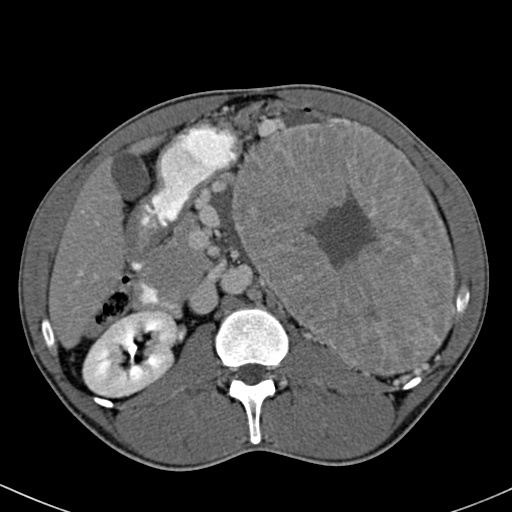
Picture 1: Axial slice of a contrast-enhanced CT, soft-tissue window.
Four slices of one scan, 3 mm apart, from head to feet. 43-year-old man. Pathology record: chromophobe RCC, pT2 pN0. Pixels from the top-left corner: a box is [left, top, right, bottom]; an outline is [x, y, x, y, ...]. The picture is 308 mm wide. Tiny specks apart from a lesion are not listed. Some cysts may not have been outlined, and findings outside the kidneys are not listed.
- Right kidney: 67 mm in long axis; outline [144, 310, 161, 310, 171, 315, 177, 328, 176, 341, 172, 349, 175, 360, 161, 378, 139, 392, 120, 398, 103, 397, 87, 388, 82, 378, 83, 360, 91, 344, 110, 324, 128, 314]
- Region outlined for the tumor in the left kidney: outline [335, 118, 354, 123, 364, 133, 359, 157, 364, 159, 363, 165, 368, 166, 368, 172, 360, 180, 369, 184, 370, 191, 374, 191, 373, 189, 380, 184, 391, 184, 399, 192, 428, 193, 449, 240, 456, 283, 449, 331, 432, 357, 407, 372, 389, 375, 365, 373, 350, 368, 327, 345, 318, 342, 287, 312, 276, 295, 265, 286, 245, 252, 232, 217, 233, 187, 239, 167, 249, 146, 262, 137, 285, 127, 304, 123, 325, 122]
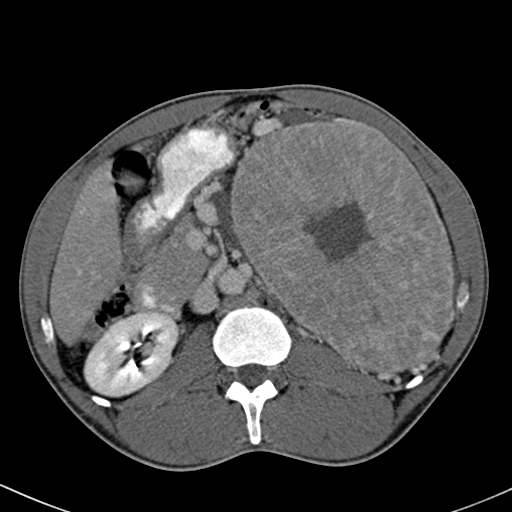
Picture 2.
- Right kidney: 66 × 43 mm; outline [156, 312, 170, 315, 175, 320, 178, 339, 172, 350, 172, 362, 156, 379, 135, 392, 120, 397, 107, 397, 95, 392, 87, 384, 83, 377, 83, 366, 88, 351, 116, 320, 136, 313]
- Region outlined for the tumor in the left kidney: outline [336, 118, 352, 121, 363, 125, 369, 135, 363, 142, 363, 153, 360, 157, 364, 158, 366, 166, 375, 171, 374, 176, 369, 169, 368, 175, 364, 179, 369, 187, 374, 187, 377, 191, 385, 184, 389, 186, 392, 183, 400, 191, 428, 194, 448, 238, 454, 274, 450, 327, 428, 362, 410, 369, 387, 373, 369, 372, 345, 363, 331, 346, 300, 326, 268, 292, 233, 230, 231, 214, 233, 177, 245, 149, 254, 140, 278, 128, 299, 123, 332, 121]
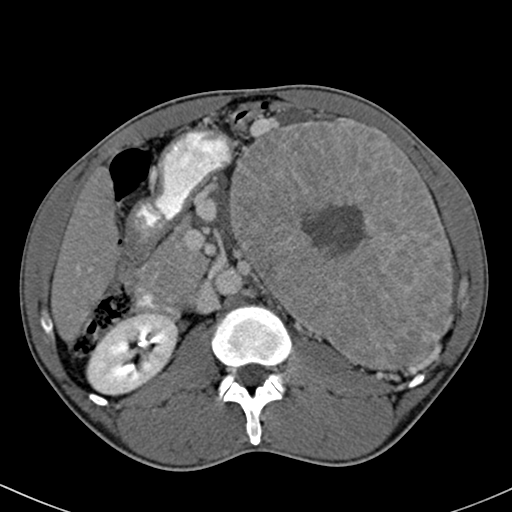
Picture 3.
- Right kidney: 64 × 40 mm; outline [143, 313, 166, 315, 176, 323, 178, 337, 170, 360, 147, 383, 129, 393, 111, 395, 97, 392, 88, 382, 86, 366, 91, 351, 108, 329, 120, 319]
- Region outlined for the tumor in the left kidney (part 1 of 2): outline [339, 118, 362, 125, 366, 130, 374, 132, 362, 151, 370, 168, 365, 183, 376, 191, 404, 186, 410, 190, 416, 189, 428, 192, 449, 244, 453, 266, 453, 300, 449, 327, 425, 362, 394, 370, 370, 369, 351, 363, 328, 340, 309, 333, 300, 326, 270, 293, 251, 263, 244, 256, 234, 236, 229, 204, 229, 189, 238, 158, 257, 137, 274, 128, 293, 123, 333, 121]
- Region outlined for the tumor in the left kidney (part 2 of 2): box [373, 173, 377, 178]
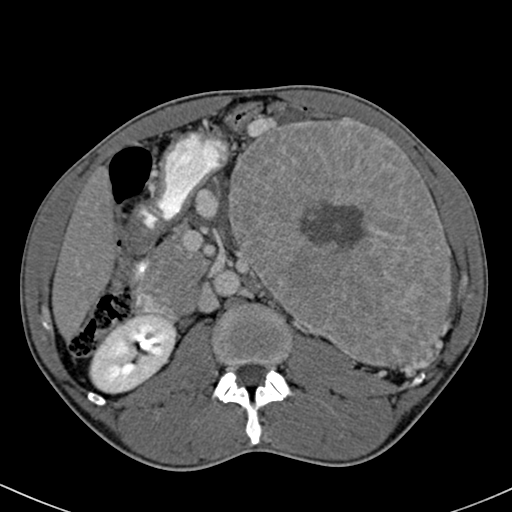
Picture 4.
- Right kidney: 61 × 38 mm; outline [136, 315, 159, 315, 170, 320, 176, 329, 176, 342, 167, 363, 156, 374, 135, 388, 120, 393, 102, 392, 93, 385, 88, 374, 93, 351, 112, 328]
- Region outlined for the tumor in the left kidney (part 1 of 2): outline [342, 118, 357, 122, 366, 129, 373, 131, 374, 138, 369, 141, 368, 148, 361, 152, 363, 163, 368, 167, 367, 173, 361, 178, 365, 179, 366, 183, 370, 183, 375, 177, 377, 178, 373, 185, 378, 188, 387, 184, 389, 189, 394, 186, 398, 189, 401, 184, 406, 188, 424, 189, 428, 192, 450, 249, 451, 300, 444, 331, 424, 359, 390, 368, 376, 367, 350, 358, 328, 339, 309, 333, 299, 327, 291, 315, 264, 287, 244, 258, 233, 236, 229, 221, 228, 197, 231, 176, 239, 154, 249, 142, 272, 128, 288, 123, 332, 121]
- Region outlined for the tumor in the left kidney (part 2 of 2): box [385, 144, 392, 147]